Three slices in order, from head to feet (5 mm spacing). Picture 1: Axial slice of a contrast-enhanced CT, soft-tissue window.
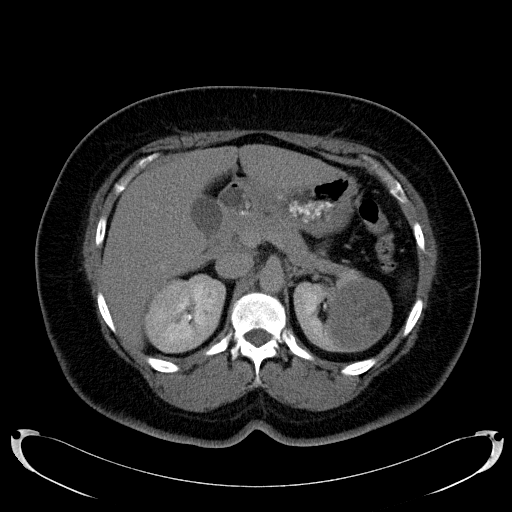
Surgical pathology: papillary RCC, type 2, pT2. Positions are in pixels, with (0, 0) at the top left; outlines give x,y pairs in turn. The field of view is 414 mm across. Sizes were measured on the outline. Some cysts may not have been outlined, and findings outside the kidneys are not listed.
FINDINGS:
1. Right kidney: 77 × 57 mm; outline (204,274,222,281,225,289,223,308,218,325,208,339,191,350,172,353,160,351,149,343,144,329,144,317,149,302,166,281).
2. The left kidney is seen; outline (350,269,356,270,364,276,352,278,335,288,327,299,328,336,334,344,349,351,324,350,311,343,301,329,294,309,294,289,302,281,320,281,320,277,326,276,334,280,336,276).
3. Mass in the left kidney: 62 × 54 mm; outline (365,277,377,281,386,291,391,304,390,324,381,338,364,350,351,351,334,344,327,334,328,299,335,288,344,282).
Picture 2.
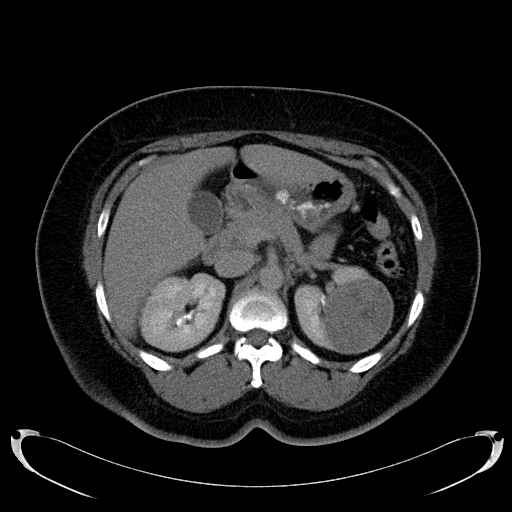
FINDINGS:
1. The picture shows the right kidney, 79 mm in long axis; outline (197,273,204,273,223,282,225,290,218,319,208,337,197,345,182,351,163,351,149,344,142,338,138,321,140,312,151,288,166,276,189,278).
2. The picture shows the left kidney, outline (338,266,358,266,372,276,344,281,327,294,323,307,323,328,327,341,336,351,321,347,308,339,301,329,294,302,295,291,303,284,312,283,324,289,331,272).
3. The picture shows a mass in the left kidney, 67 × 58 mm; outline (360,277,373,277,383,283,390,294,393,310,389,329,374,347,366,351,356,353,337,351,328,341,324,328,324,308,327,295,344,282).
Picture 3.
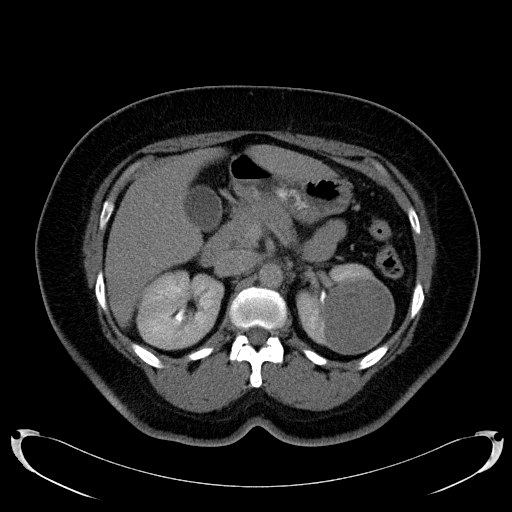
FINDINGS:
1. The right kidney is seen (79 mm in long axis); outline (181,269,191,277,203,273,222,282,223,297,211,330,196,343,181,349,165,350,149,344,140,337,135,323,137,305,144,288,156,277).
2. The picture shows the left kidney, outline (335,264,362,264,377,279,363,276,345,277,328,290,322,302,321,317,323,335,329,348,315,342,301,326,296,303,297,293,301,289,308,287,315,277,323,272,328,272).
3. The picture shows a mass in the left kidney, 68 × 58 mm; outline (345,278,376,279,388,288,394,304,389,331,375,346,365,351,342,353,334,351,327,344,322,317,323,302,328,291).